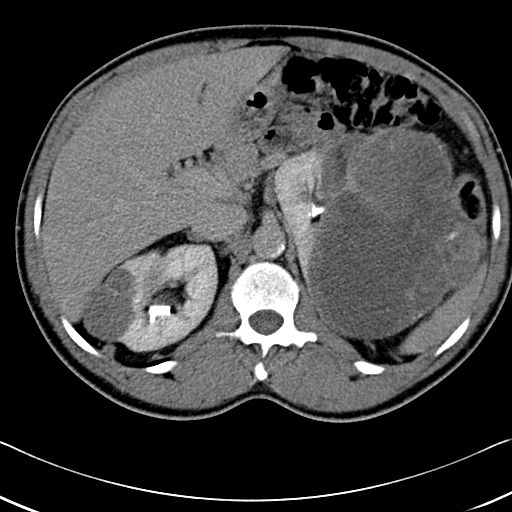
Picture 1: Axial slice of a delayed-phase CT, soft-tissue window.
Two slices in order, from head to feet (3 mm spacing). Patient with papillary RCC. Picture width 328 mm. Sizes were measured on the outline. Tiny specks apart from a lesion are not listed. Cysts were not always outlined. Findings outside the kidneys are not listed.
- Right kidney: 85 × 63 mm
- Left kidney
- Tumor in the left kidney (part 1 of 2): 10 × 7 mm
- Tumor in the left kidney (part 2 of 2): 142 mm in long axis
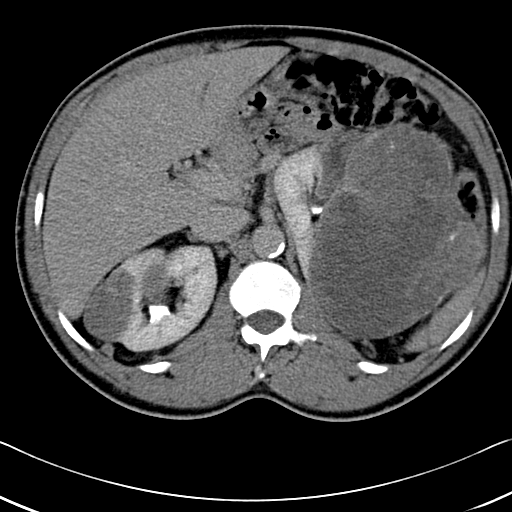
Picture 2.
- Right kidney
- Left kidney
- Tumor in the left kidney: 142 mm in long axis